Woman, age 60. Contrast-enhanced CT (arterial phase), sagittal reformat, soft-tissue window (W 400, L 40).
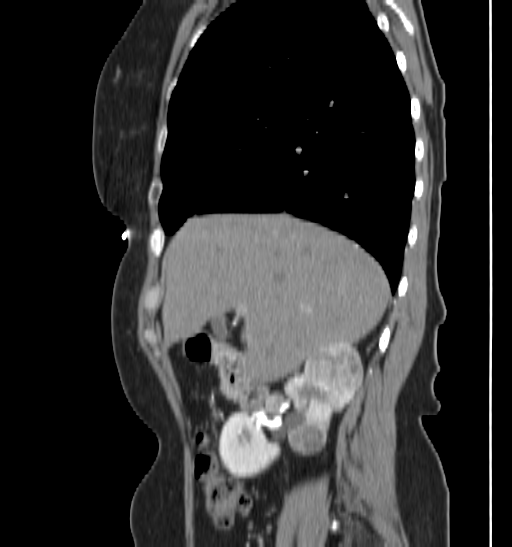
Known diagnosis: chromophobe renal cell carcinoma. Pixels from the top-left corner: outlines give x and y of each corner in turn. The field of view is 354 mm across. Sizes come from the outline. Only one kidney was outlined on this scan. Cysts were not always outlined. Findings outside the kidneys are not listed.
| Finding | Details | Position |
|---|---|---|
| Right kidney | – | <outline>303 370 305 381 332 404 354 392 345 407 331 416 325 440 318 426 308 424 302 413 290 407 285 422 289 432 280 440 280 454 264 471 253 477 236 477 221 463 218 439 223 422 235 412 260 411 270 396 277 391 281 393 288 378</outline> |
| Tumor in the right kidney | 3.3 × 2.4 cm, about 40 HU | <outline>297 412 301 413 305 418 307 424 317 426 322 430 324 441 320 450 311 455 303 455 293 449 288 441 288 436 290 431 287 428 286 423 287 418 291 413</outline> |